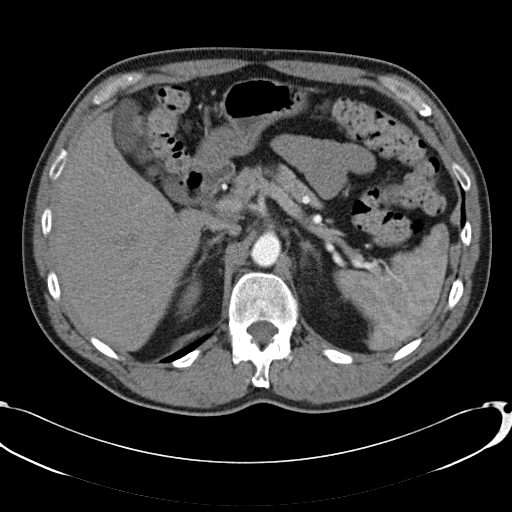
Picture 1: Axial slice of a contrast-enhanced CT (arterial phase), soft-tissue window (W 400, L 50).
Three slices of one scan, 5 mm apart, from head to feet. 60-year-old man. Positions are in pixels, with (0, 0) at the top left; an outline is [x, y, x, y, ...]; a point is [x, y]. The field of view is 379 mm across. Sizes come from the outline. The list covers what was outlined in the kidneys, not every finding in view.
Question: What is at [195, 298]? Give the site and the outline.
Answer: Right kidney, averaging 15 HU; outline [194, 278, 200, 283, 201, 289, 197, 301, 192, 306, 190, 311, 185, 316, 183, 316, 177, 312, 179, 308, 177, 304, 182, 293, 188, 285, 190, 280].
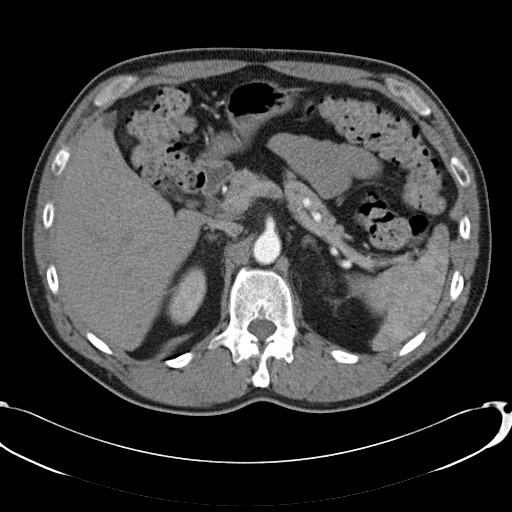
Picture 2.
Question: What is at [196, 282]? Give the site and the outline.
Answer: Right kidney, 4.6 × 2.5 cm, about 85 HU; outline [198, 266, 202, 268, 206, 283, 203, 300, 194, 316, 186, 322, 174, 323, 166, 311, 171, 291, 189, 268].
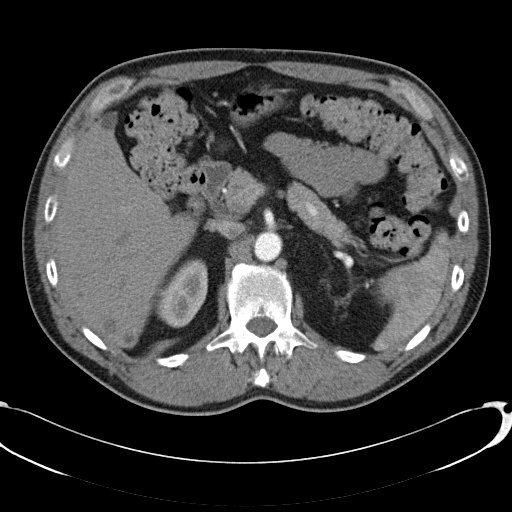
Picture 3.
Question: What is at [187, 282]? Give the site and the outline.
Answer: Right kidney, 5.5 × 3.2 cm, averaging 80 HU; outline [201, 259, 206, 265, 208, 280, 204, 302, 186, 325, 171, 326, 156, 312, 160, 292, 182, 262].